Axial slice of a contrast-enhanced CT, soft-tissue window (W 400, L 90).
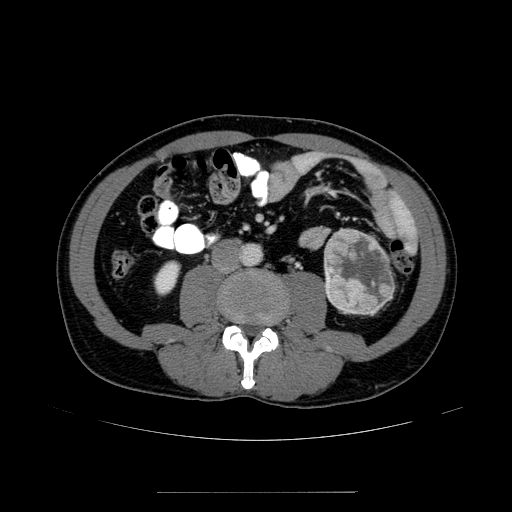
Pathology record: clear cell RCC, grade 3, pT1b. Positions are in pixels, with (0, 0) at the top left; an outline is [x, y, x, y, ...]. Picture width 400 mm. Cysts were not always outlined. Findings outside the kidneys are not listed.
The picture shows the right kidney, 3.1 × 1.8 cm, mean 185 HU; outline [170, 260, 175, 260, 180, 263, 180, 274, 176, 284, 172, 291, 166, 295, 160, 296, 157, 295, 154, 287, 154, 276, 159, 268, 165, 262]. A tumor in the left kidney is seen (7.3 × 5.6 cm, mean 100 HU); outline [340, 228, 354, 228, 372, 235, 389, 256, 396, 288, 393, 299, 373, 315, 342, 313, 327, 298, 325, 244].